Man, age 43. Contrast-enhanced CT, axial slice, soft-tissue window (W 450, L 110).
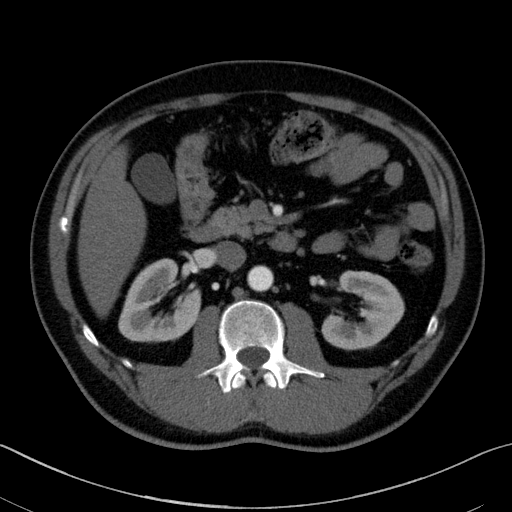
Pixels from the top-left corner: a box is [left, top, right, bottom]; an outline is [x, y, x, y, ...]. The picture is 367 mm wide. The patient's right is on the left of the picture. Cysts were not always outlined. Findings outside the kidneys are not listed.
The right kidney is seen (66 × 54 mm); outline [171, 258, 179, 269, 182, 268, 188, 274, 171, 290, 172, 293, 167, 293, 153, 307, 151, 313, 154, 315, 161, 311, 172, 311, 174, 299, 193, 281, 201, 294, 200, 310, 195, 322, 184, 334, 173, 340, 143, 342, 124, 337, 118, 329, 118, 319, 133, 279, 142, 269, 158, 259]. Left kidney (part 1 of 2): 6 × 3 mm; box [332, 297, 340, 301]. The left kidney (part 2 of 2) is seen (64 mm in long axis); outline [347, 270, 366, 271, 387, 278, 397, 288, 404, 303, 400, 321, 386, 337, 369, 347, 341, 348, 327, 341, 321, 332, 323, 320, 332, 309, 344, 313, 346, 319, 363, 320, 358, 313, 361, 298, 336, 288, 339, 276].